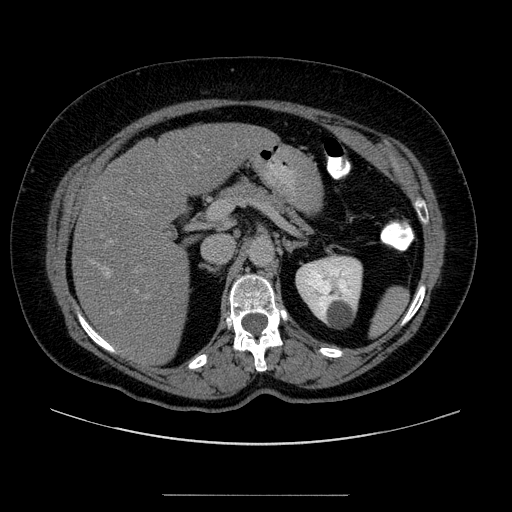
Picture 1: Axial slice of a contrast-enhanced CT (delayed phase), soft-tissue window (W 400, L 90).
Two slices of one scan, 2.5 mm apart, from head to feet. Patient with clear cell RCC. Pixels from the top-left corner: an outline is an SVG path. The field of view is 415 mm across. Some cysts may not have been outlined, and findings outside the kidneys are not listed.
[{"finding": "left kidney", "details": "60 × 55 mm, averaging 175 HU", "outline": "M331 254L349 255L357 258L363 268L355 314L350 304L340 299L332 300L325 314L328 326L313 315L295 285V274L298 267Z"}, {"finding": "left renal cyst", "details": "25 × 24 mm, averaging 20 HU", "outline": "M340 299L350 304L353 309L354 316L352 322L349 326L343 328H334L329 327L326 314L327 308L332 300Z"}]
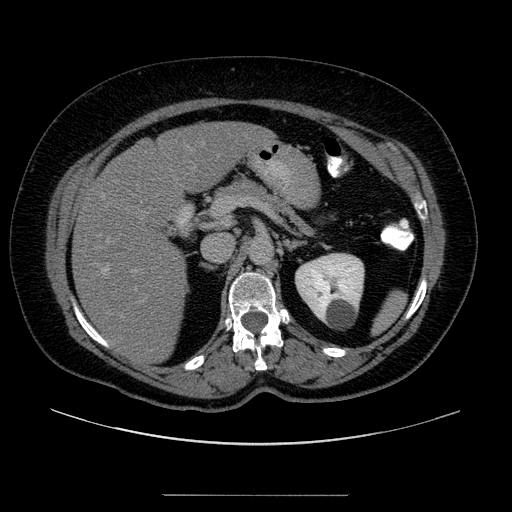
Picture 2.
[{"finding": "left kidney", "details": "62 × 58 mm, averaging 175 HU", "outline": "M352 254L360 258L364 266L363 291L357 313L353 304L341 297L332 298L325 309L328 326L304 303L296 289L294 275L298 267L322 255Z"}, {"finding": "left renal cyst", "details": "28 mm in long axis, about 20 HU", "outline": "M341 298L353 305L356 312V315L353 324L350 327L342 329L332 328L329 327L326 319V309L329 302L332 299Z"}]